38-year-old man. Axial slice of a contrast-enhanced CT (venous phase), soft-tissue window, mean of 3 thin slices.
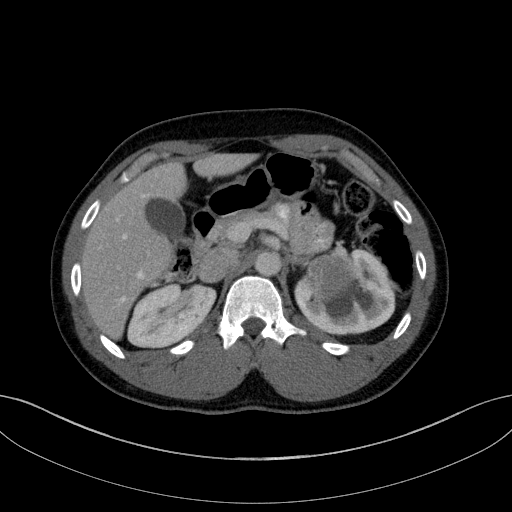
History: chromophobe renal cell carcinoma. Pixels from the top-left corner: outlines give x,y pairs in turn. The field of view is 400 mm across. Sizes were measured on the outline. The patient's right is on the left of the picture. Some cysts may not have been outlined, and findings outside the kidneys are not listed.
The picture shows the right kidney, 78 × 44 mm; outline (171,284,178,284,182,291,188,290,196,285,215,290,215,299,202,323,180,341,164,347,140,347,129,342,128,327,134,307,148,293). Mass in the left kidney: 41 × 37 mm; outline (331,252,341,256,348,256,354,268,352,283,348,292,330,301,323,301,316,296,307,282,306,276,310,262,317,256). Left kidney: outline (357,249,371,252,385,266,394,282,395,308,392,316,385,323,370,330,353,334,329,333,310,323,301,312,295,297,295,288,301,277,305,276,310,288,319,299,329,302,330,309,344,310,350,304,349,291,355,274,353,261,345,255,346,253). The picture shows a left renal cyst, 11 × 9 mm; outline (367,293,371,294,372,299,371,304,368,306,365,305,361,300,361,298,364,298,361,295).